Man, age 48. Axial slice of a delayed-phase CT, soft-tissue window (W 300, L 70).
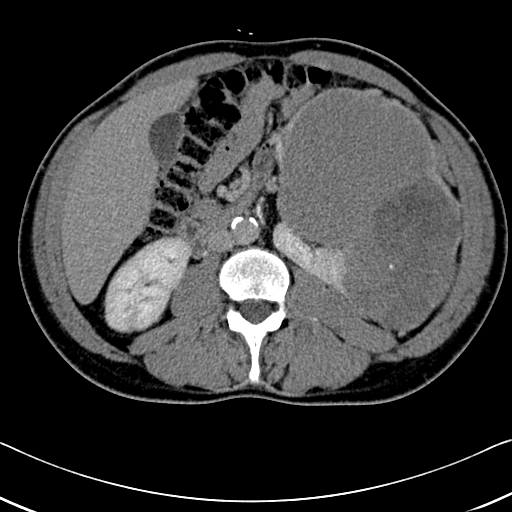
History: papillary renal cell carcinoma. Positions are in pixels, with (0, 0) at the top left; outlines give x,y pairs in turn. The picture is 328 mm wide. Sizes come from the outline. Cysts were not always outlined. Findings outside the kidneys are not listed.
FINDINGS:
1. Right kidney: 7.4 cm in long axis; outline (163,236,176,236,184,240,191,249,183,278,173,290,159,321,148,328,131,333,120,333,108,327,104,319,104,298,111,277,120,264,146,243).
2. The left kidney is seen; outline (282,222,297,237,311,246,334,253,334,280,328,282,318,278,276,248,273,238,275,225).
3. Left renal mass: 16.4 × 11.0 cm; outline (330,88,377,90,416,112,440,153,440,176,458,201,461,237,455,253,455,273,444,301,431,311,426,320,409,330,385,328,358,315,343,295,330,285,335,278,334,253,297,237,283,223,277,208,279,185,277,181,280,167,277,160,277,146,282,131,301,105,322,90).